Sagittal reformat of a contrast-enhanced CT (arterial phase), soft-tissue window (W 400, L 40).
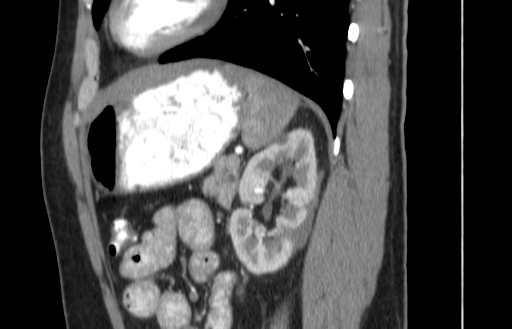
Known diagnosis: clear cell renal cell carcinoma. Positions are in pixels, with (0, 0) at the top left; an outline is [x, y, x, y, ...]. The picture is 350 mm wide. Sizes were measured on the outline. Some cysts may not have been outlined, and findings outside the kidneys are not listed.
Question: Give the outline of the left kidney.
Answer: Outline [294, 129, 307, 129, 312, 133, 314, 141, 316, 188, 308, 206, 306, 220, 284, 231, 285, 236, 294, 250, 286, 264, 274, 272, 254, 274, 239, 259, 228, 229, 231, 213, 242, 206, 239, 185, 242, 174, 252, 155, 274, 142, 280, 146, 284, 144, 288, 138, 287, 133].